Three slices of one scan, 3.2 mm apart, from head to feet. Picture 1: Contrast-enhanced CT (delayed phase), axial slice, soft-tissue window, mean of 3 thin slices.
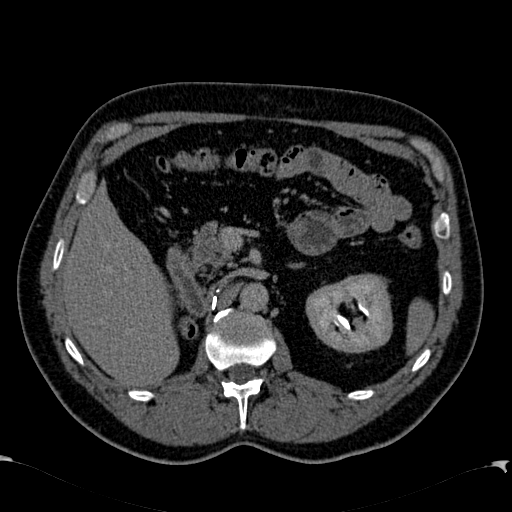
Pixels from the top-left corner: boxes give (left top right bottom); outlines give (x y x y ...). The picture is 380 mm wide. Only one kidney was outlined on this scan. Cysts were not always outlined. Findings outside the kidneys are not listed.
FINDINGS: The picture shows the left kidney, 69 mm in long axis; outline (350 275 378 275 386 281 390 299 392 327 389 340 376 349 347 353 335 350 317 339 305 310 307 296 323 285 339 282).
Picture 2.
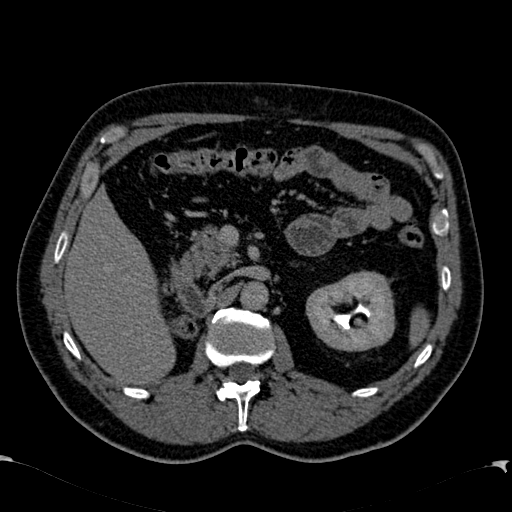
FINDINGS: The left kidney is seen (69 × 65 mm); outline (363 270 383 275 389 282 392 292 395 322 392 335 385 344 363 351 347 351 332 348 317 338 305 311 307 298 313 290).
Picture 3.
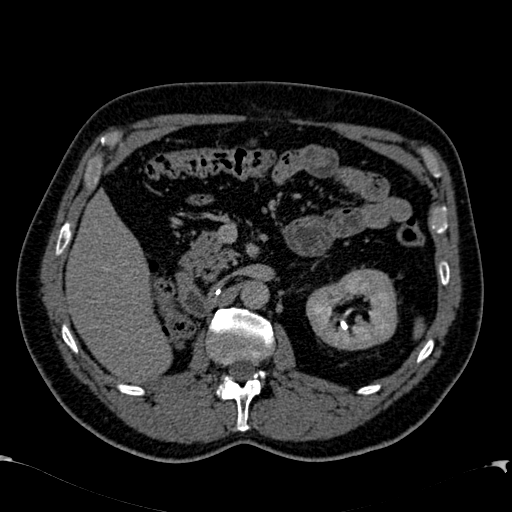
FINDINGS:
1. The left kidney (part 1 of 2) is seen; box (343 307 354 316).
2. The left kidney (part 2 of 2) is seen (70 mm in long axis); outline (354 269 381 271 391 280 396 299 397 321 390 338 371 347 352 351 339 350 317 338 306 315 309 294 315 289 337 281).